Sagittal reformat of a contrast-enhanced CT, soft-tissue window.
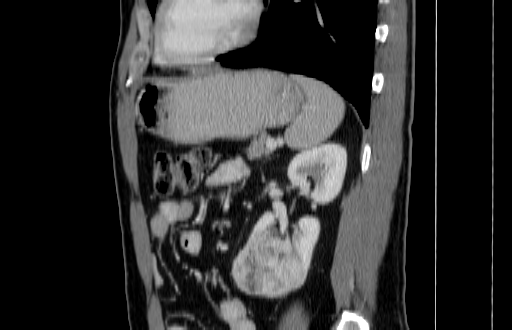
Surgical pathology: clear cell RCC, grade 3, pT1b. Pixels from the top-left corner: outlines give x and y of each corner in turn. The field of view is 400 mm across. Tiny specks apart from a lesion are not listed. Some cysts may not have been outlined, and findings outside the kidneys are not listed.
| Finding | Details | Position |
|---|---|---|
| Tumor in the left kidney | 6.2 × 5.0 cm | <outline>259 234 277 237 291 244 308 267 306 278 300 287 283 297 259 297 247 294 237 287 230 274 232 260 239 250</outline> |
| Left kidney (part 1 of 2) | – | <outline>264 212 287 212 291 224 303 215 315 215 319 219 320 232 309 267 291 244 277 236 259 233 245 245 252 228</outline> |
| Left kidney (part 2 of 2) | 5.7 cm in long axis | <outline>334 141 343 145 347 152 346 172 336 198 327 204 312 204 298 194 296 189 287 191 290 181 287 170 294 155 299 151</outline> |